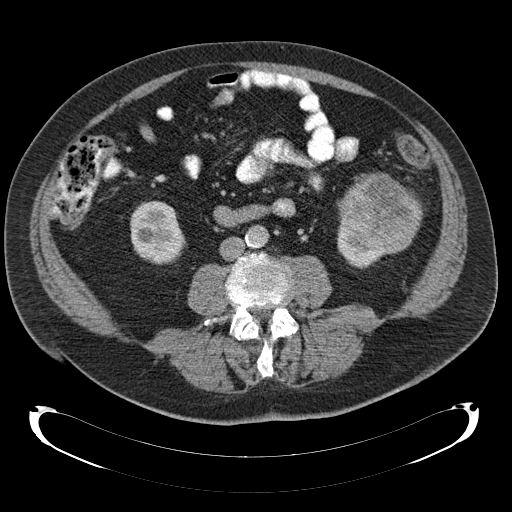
Picture 1: Axial slice of a contrast-enhanced CT (venous phase), soft-tissue window (W 400, L 40).
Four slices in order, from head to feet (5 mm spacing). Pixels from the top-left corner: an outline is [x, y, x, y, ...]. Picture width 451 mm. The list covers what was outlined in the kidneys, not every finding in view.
[{"finding": "right renal cyst", "details": "15 × 14 mm, about 25 HU", "outline": "[142, 228, 150, 229, 152, 235, 151, 240, 149, 242, 143, 242, 138, 239, 137, 234, 139, 229]"}, {"finding": "right kidney", "details": "58 × 46 mm, averaging 110 HU", "outline": "[162, 202, 174, 210, 185, 241, 180, 255, 169, 263, 154, 263, 135, 252, 130, 236, 130, 218, 142, 203]"}, {"finding": "left kidney", "details": "about 110 HU", "outline": "[340, 225, 367, 248, 380, 252, 383, 255, 369, 266, 361, 268, 350, 265, 337, 248, 338, 228]"}, {"finding": "left renal mass", "details": "77 mm in long axis, mean 65 HU", "outline": "[363, 174, 386, 174, 414, 192, 421, 202, 422, 214, 418, 229, 409, 246, 396, 253, 384, 254, 368, 248, 341, 225, 337, 201]"}]
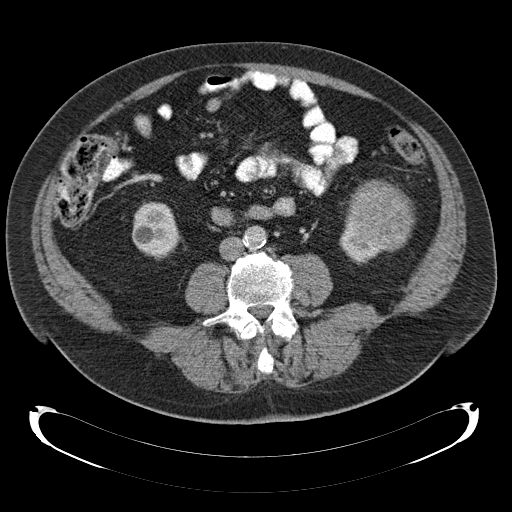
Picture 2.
[{"finding": "right renal cyst", "details": "18 × 16 mm, averaging 10 HU", "outline": "[141, 226, 151, 227, 153, 233, 153, 238, 147, 243, 140, 243, 135, 239, 135, 231]"}, {"finding": "right kidney", "details": "52 × 42 mm, about 110 HU", "outline": "[150, 202, 169, 206, 180, 236, 174, 252, 158, 260, 137, 249, 132, 239, 135, 212, 142, 204]"}, {"finding": "left kidney", "details": "averaging 100 HU", "outline": "[344, 226, 352, 231, 361, 242, 381, 252, 375, 257, 359, 264, 352, 261, 345, 254, 339, 244, 339, 239]"}, {"finding": "left renal mass", "details": "67 × 60 mm, about 65 HU", "outline": "[382, 179, 398, 187, 413, 203, 415, 223, 410, 237, 402, 247, 391, 251, 370, 247, 361, 242, 345, 225, 351, 195, 365, 181]"}]
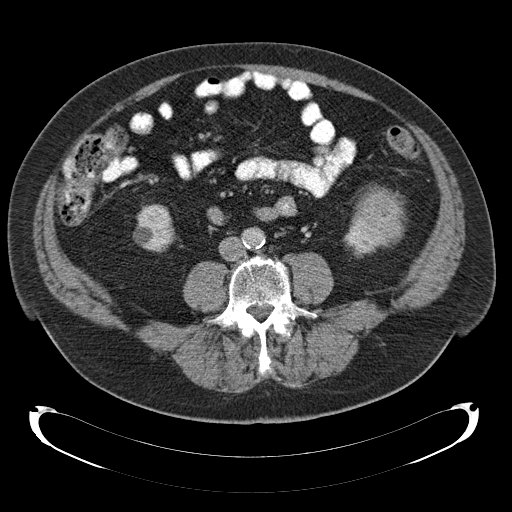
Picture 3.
[{"finding": "right renal cyst", "details": "19 × 16 mm, averaging 10 HU", "outline": "[137, 227, 151, 228, 152, 237, 147, 243, 141, 244, 135, 242, 133, 234]"}, {"finding": "right kidney", "details": "44 mm in long axis, about 105 HU", "outline": "[146, 205, 164, 205, 172, 221, 174, 240, 167, 249, 160, 252, 145, 249, 141, 246, 153, 236, 151, 228, 136, 227, 136, 215]"}, {"finding": "left kidney", "outline": "[350, 225, 357, 228, 370, 244, 377, 247, 375, 251, 359, 257, 353, 255, 352, 250, 347, 247, 343, 240]"}, {"finding": "edge of the left renal mass", "details": "58 × 50 mm", "outline": "[370, 184, 398, 192, 404, 197, 407, 219, 404, 234, 391, 246, 371, 244, 351, 224, 359, 196]"}]
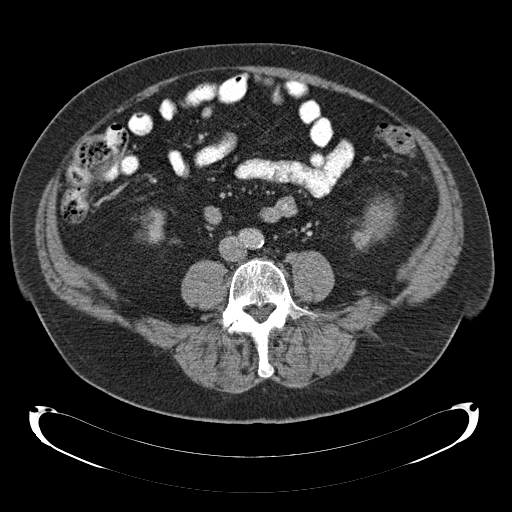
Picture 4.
[{"finding": "right renal cyst", "details": "13 × 9 mm, about −15 HU", "outline": "[140, 230, 146, 230, 148, 231, 149, 238, 147, 240, 135, 237, 135, 234]"}, {"finding": "right kidney", "details": "31 × 19 mm, averaging 60 HU", "outline": "[152, 209, 162, 211, 164, 215, 163, 219, 164, 222, 162, 227, 163, 238, 157, 243, 151, 243, 148, 241, 150, 234, 143, 220, 147, 212]"}, {"finding": "left kidney", "details": "18 mm in long axis, mean 60 HU", "outline": "[361, 229, 364, 232, 366, 233, 371, 241, 368, 247, 363, 249, 359, 249, 356, 247, 353, 242, 352, 236, 355, 231]"}, {"finding": "edge of the left renal mass", "details": "42 mm in long axis", "outline": "[378, 196, 382, 196, 383, 199, 391, 198, 396, 213, 394, 223, 385, 237, 371, 240, 362, 229, 366, 207, 369, 205, 373, 198]"}]
Tissue diagnosis of the left renal mass: renal cell carcinoma of the clear cell type.